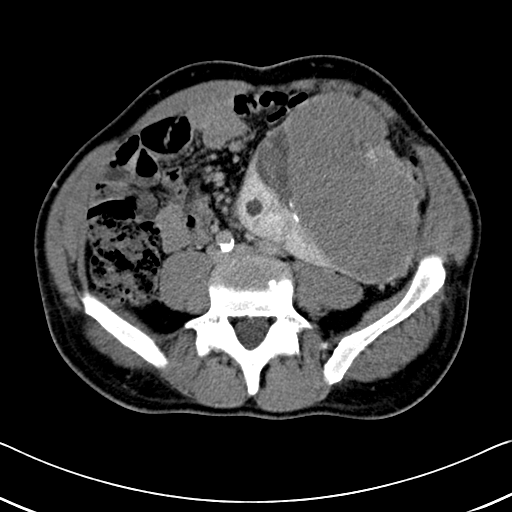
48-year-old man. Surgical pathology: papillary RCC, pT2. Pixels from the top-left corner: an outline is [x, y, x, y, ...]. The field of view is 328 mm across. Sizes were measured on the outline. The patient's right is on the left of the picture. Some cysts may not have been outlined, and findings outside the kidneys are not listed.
- Left kidney: outline [253, 157, 254, 169, 262, 184, 293, 213, 304, 241, 327, 266, 318, 266, 295, 258, 273, 243, 255, 237, 242, 225, 236, 211, 236, 200, 249, 161]
- Left renal mass: 13.0 cm in long axis; outline [335, 91, 369, 103, 386, 125, 385, 145, 420, 187, 416, 250, 409, 269, 400, 278, 388, 282, 364, 283, 328, 266, 304, 241, 293, 212, 262, 183, 255, 168, 254, 155, 267, 131, 280, 124, 290, 109, 305, 99, 320, 92]
Delayed-phase CT, axial slice, soft-tissue window (W 300, L 70).